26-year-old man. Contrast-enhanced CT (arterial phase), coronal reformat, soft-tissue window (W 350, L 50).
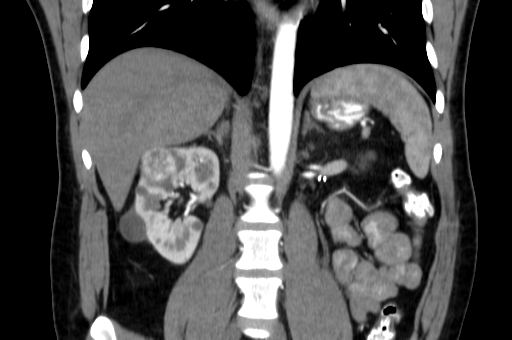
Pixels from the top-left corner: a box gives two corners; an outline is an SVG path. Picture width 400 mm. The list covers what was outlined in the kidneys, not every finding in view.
- Right renal cyst (no. 1): 26 × 20 mm, about 0 HU; outline M133 210L145 222L146 237L142 241H130L121 232V219L128 211Z
- Tumor in the upper pole of the right kidney: 32 × 30 mm, about 90 HU; outline M155 144L170 148L175 155L176 172L162 182L152 181L143 177L140 173L139 166L141 153L146 147Z
- Right kidney: outline M193 144L205 146L213 150L218 158V187L212 198H205L204 202L197 205L191 212L199 219L192 222L191 225L193 229L201 230L199 241L188 260L182 264H174L160 256L153 245L147 241L146 222L133 208L135 189L139 194L145 189L137 187L140 175L152 182L162 183L176 173V155L171 148Z
- Right renal cyst (no. 2): 8 × 6 mm; box x1=205 y1=198 x2=211 y2=206
- Outer part of the right renal cyst (no. 3): 4 × 3 mm; box x1=210 y1=183 x2=213 y2=187
Pathology of the tumor in the upper pole of the right kidney: clear cell renal cell carcinoma.